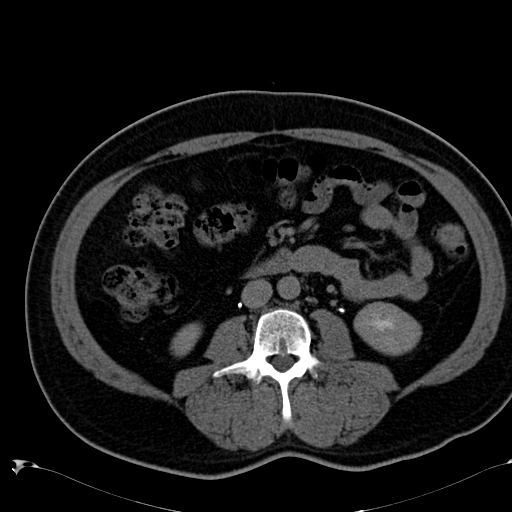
Picture 1: Delayed-phase CT, axial slice, soft-tissue window.
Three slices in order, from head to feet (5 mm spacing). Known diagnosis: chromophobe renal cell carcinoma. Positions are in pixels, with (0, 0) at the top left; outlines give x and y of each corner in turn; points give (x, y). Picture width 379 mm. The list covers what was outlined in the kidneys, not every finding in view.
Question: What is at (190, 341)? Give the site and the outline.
Answer: Right kidney, 3.2 × 1.8 cm; <outline>191 322 198 322 202 323 202 333 193 349 180 357 176 357 171 354 169 348 170 343 175 332 180 327</outline>.
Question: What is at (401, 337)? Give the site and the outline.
Answer: Left kidney, 5.1 × 3.8 cm; <outline>369 303 391 303 420 325 419 339 408 352 395 356 383 354 370 347 355 331 354 319 358 311</outline>.
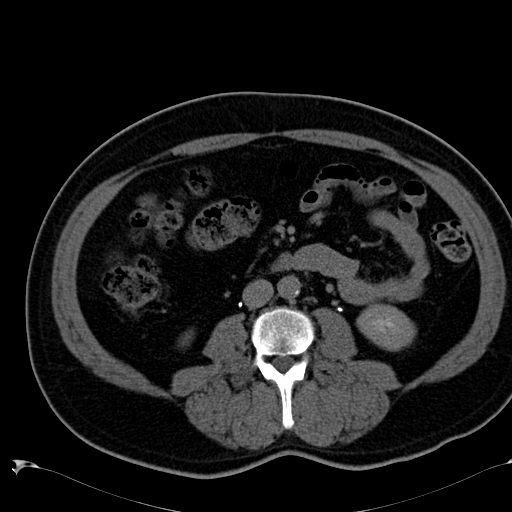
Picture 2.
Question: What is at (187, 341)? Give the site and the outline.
Answer: Right kidney, 1.5 × 0.8 cm; <outline>188 330 193 331 193 335 188 344 180 346 179 339 181 334</outline>.
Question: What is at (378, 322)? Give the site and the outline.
Answer: Left kidney, 4.6 × 3.4 cm; <outline>387 304 404 312 414 324 416 332 408 346 397 351 388 351 377 346 359 330 356 323 357 318 369 305</outline>.
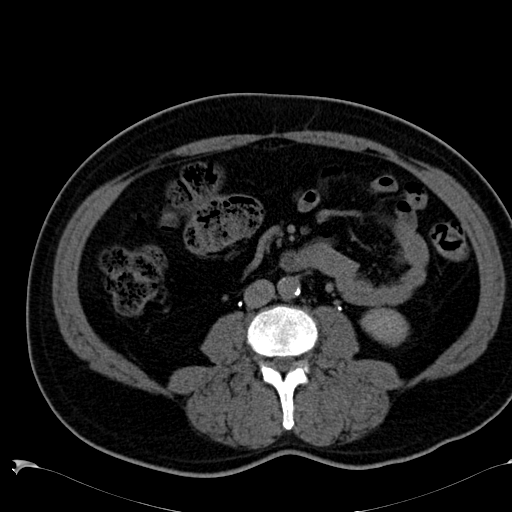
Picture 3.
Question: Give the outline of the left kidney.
Answer: <outline>384 307 399 312 408 325 408 333 396 346 390 346 366 332 360 321 370 309</outline>, 3.7 × 2.6 cm.